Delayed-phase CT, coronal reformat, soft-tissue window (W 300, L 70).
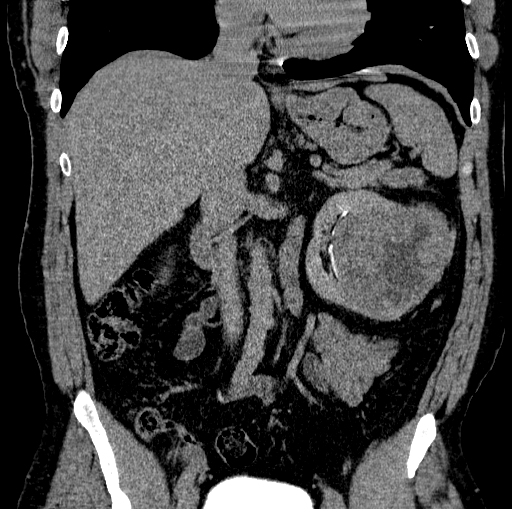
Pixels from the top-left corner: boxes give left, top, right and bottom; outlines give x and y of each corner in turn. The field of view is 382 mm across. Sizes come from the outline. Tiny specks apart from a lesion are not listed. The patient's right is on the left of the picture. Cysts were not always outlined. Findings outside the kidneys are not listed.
The right kidney is seen; <box>158 274 168 284</box>. The picture shows the left kidney, about 80 HU; <outline>355 189 370 190 381 197 352 208 346 216 339 219 333 229 334 287 338 304 328 302 313 289 306 273 306 252 313 238 313 224 317 213 327 198 336 193</outline>. The picture shows a mass in the left kidney, 104 mm in long axis, averaging 50 HU; <outline>380 198 408 207 417 203 430 204 445 214 448 227 454 231 450 257 438 281 420 303 400 319 376 320 340 305 335 287 333 234 336 224 358 205</outline>.
Pathology of the mass in the left kidney: clear cell RCC.